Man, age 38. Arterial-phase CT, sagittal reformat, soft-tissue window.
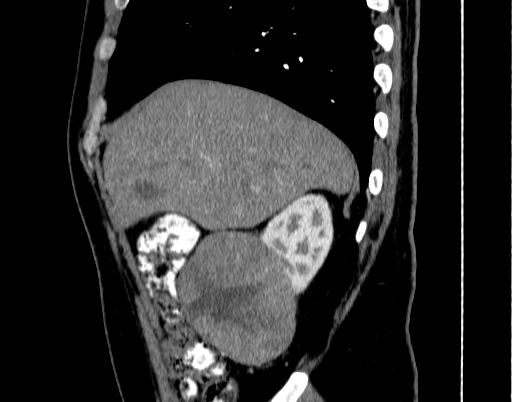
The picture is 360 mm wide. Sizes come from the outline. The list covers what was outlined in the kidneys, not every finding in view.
A tumor in the right kidney is seen (10.0 cm in long axis). Right kidney.
Tissue diagnosis of the tumor in the right kidney: chromophobe renal cell carcinoma.